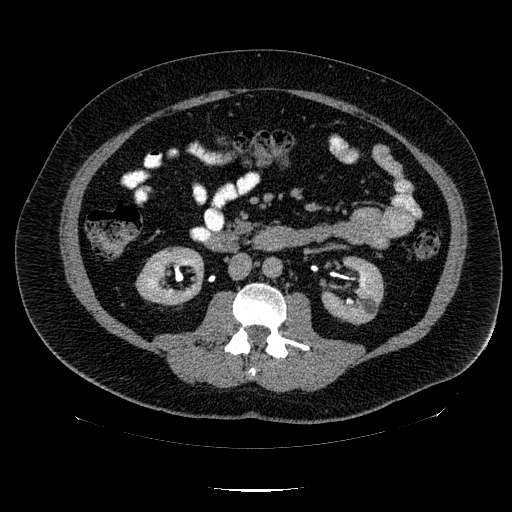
Axial slice of a contrast-enhanced CT, soft-tissue window (W 360, L 60).
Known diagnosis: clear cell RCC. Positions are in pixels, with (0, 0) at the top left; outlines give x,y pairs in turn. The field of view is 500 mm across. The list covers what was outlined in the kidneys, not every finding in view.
Right kidney: 71 × 57 mm, averaging 115 HU; outline (173,247,186,247,200,254,203,262,203,279,199,292,181,304,165,305,148,301,138,292,135,282,152,254,165,248,170,253). The picture shows the left kidney, about 105 HU; outline (353,256,366,260,379,269,382,276,383,295,375,316,357,325,332,316,321,299,323,280,341,287,346,283,345,279,329,274,333,270,340,274,349,272,345,266,337,269,337,264,343,264,343,257).